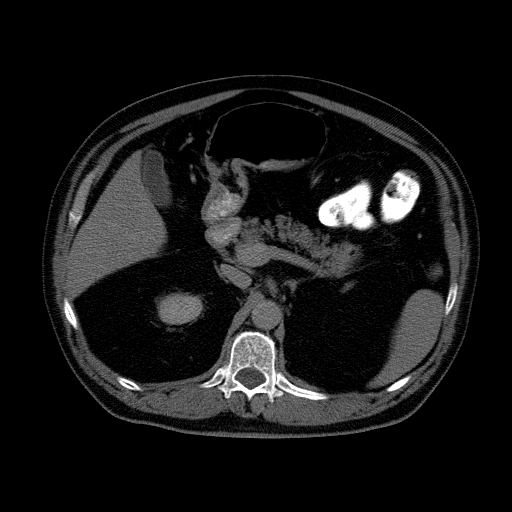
Picture 1: Contrast-enhanced CT (delayed phase), axial slice, soft-tissue window (W 450, L 110).
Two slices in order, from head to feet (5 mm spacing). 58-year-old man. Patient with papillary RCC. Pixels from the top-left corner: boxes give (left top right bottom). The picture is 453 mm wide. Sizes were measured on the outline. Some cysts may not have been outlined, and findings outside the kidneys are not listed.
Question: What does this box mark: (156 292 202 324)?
Answer: Right kidney, 43 × 30 mm, averaging 85 HU.
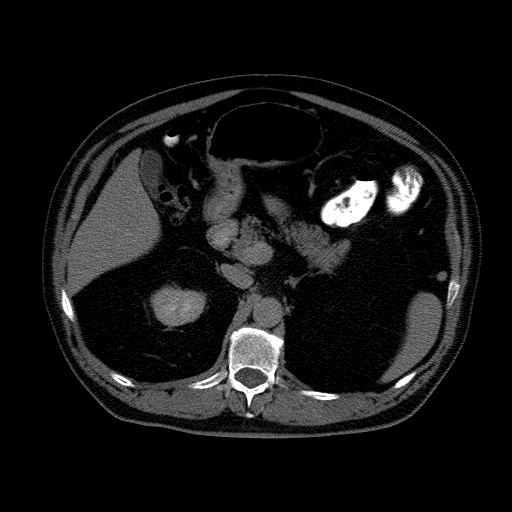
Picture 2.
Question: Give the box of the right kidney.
Answer: Box (150 286 205 326), 50 mm in long axis, about 90 HU.